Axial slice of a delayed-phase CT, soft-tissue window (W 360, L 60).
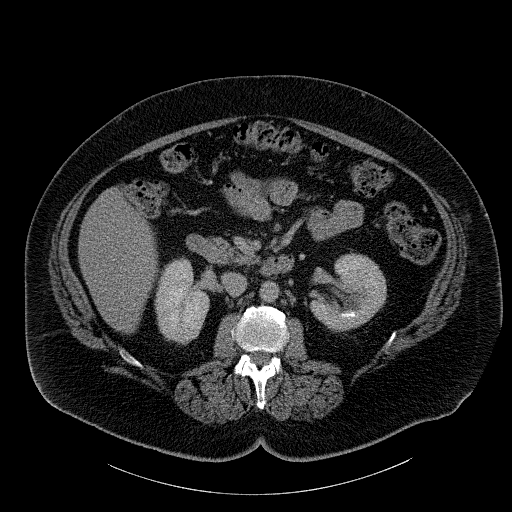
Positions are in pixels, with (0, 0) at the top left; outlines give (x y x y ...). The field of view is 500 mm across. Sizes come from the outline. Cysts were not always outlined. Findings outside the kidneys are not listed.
FINDINGS:
1. The right kidney is seen (86 × 54 mm, mean 90 HU); outline (180 257 190 260 194 279 202 281 209 299 209 307 198 335 185 344 164 339 158 329 154 310 155 290 161 270 170 260).
2. The left kidney is seen (81 × 66 mm); outline (350 253 365 255 382 271 386 286 385 302 370 320 360 326 333 331 314 316 310 309 313 298 310 293 317 290 331 298 333 293 328 285 320 281 327 273 335 277 336 259).